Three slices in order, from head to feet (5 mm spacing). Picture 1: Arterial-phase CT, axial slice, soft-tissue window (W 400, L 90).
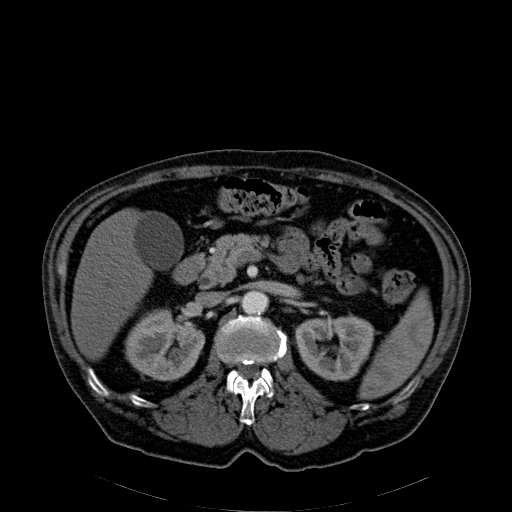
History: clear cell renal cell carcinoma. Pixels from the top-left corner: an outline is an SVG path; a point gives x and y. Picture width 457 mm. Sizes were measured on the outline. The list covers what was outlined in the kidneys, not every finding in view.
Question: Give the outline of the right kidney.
Answer: Outline M156 308L170 309L173 318L180 315L204 335V344L196 363L184 376L175 380L162 381L135 370L125 357L124 342L129 329L145 313Z, 74 × 66 mm, mean 70 HU.
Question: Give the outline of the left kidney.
Answer: Outline M351 315L368 321L374 329L367 358L355 376L346 380L326 379L303 361L295 333L305 320Z, 71 mm in long axis, about 70 HU.
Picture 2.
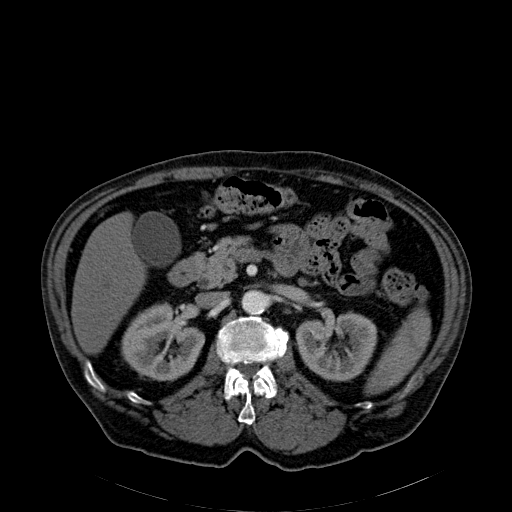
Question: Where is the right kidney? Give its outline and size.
Answer: Outline M159 303H168L187 318L188 325L198 328L204 335V343L191 370L171 381H160L140 375L124 360L121 353L124 332L131 320L139 312Z, 76 × 70 mm, mean 70 HU.
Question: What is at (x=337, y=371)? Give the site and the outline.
Answer: Left kidney, 73 × 62 mm, mean 65 HU; outline M345 313L360 314L370 319L376 329L374 349L360 373L348 380L336 381L326 379L310 370L298 349L296 332L298 326L309 320L317 319L323 321L324 316L328 314L336 318Z.
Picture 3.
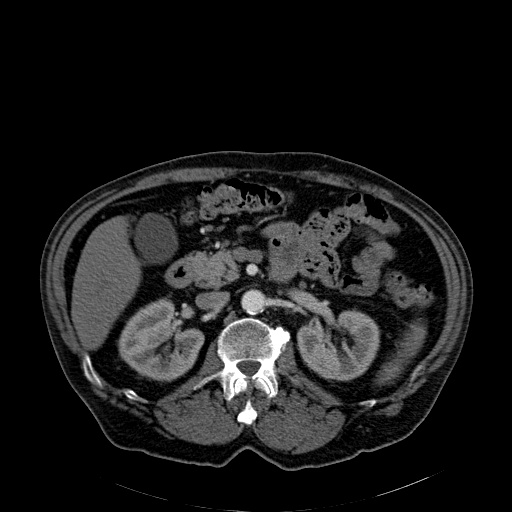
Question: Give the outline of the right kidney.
Answer: Outline M161 298L170 299L176 311L186 316L182 329H198L204 338L192 367L169 381L140 375L121 359L118 344L127 320L139 308Z, 78 × 73 mm, mean 70 HU.
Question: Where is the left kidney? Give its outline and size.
Answer: Outline M349 310L364 313L376 324L379 330V342L374 359L360 376L348 380L325 378L307 366L298 348L297 335L302 325L312 319H317L324 328L327 325L324 316L333 314L335 319L340 313Z, 75 × 61 mm, averaging 75 HU.